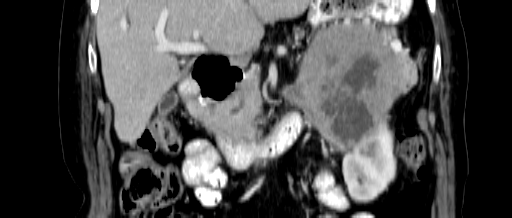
TECHNIQUE: Coronal reformat of a contrast-enhanced CT, soft-tissue window.
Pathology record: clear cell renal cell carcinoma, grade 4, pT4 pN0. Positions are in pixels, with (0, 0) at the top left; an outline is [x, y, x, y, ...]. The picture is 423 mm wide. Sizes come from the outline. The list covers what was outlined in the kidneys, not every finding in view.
FINDINGS:
1. Region outlined for the mass in the left kidney: outline [334, 21, 367, 21, 378, 28, 384, 40, 379, 52, 383, 87, 390, 93, 397, 94, 398, 97, 389, 110, 389, 117, 386, 126, 373, 141, 358, 144, 348, 150, 340, 150, 333, 147, 308, 122, 301, 107, 302, 97, 296, 79, 304, 52, 318, 28].
2. The picture shows the left kidney, 69 × 47 mm; outline [388, 125, 394, 135, 393, 152, 397, 160, 396, 175, 386, 189, 369, 202, 356, 202, 351, 198, 343, 178, 342, 157, 351, 148, 373, 141].